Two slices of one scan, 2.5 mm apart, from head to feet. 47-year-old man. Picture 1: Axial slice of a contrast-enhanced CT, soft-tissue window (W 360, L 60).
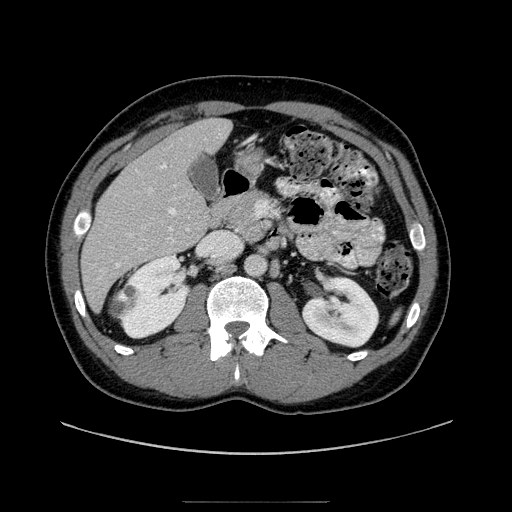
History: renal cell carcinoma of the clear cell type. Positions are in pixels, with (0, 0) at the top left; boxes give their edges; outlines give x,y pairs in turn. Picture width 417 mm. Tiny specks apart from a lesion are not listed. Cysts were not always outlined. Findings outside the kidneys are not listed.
| Finding | Details | Position |
|---|---|---|
| Region outlined for the tumor in the right kidney | – | outline (128,285,134,286,136,289,136,295,134,308,119,318,112,317,108,311,109,302,111,297,120,293,121,289,124,286) |
| Right kidney | 76 × 51 mm, averaging 170 HU | outline (174,256,180,263,181,278,189,287,183,307,165,329,141,338,130,337,118,319,134,308,137,289,131,284,123,286,145,263) |
| Left kidney | 63 × 55 mm | outline (341,276,354,280,366,291,378,310,375,329,361,345,354,347,329,341,311,331,303,319,302,310,306,302,331,277) |
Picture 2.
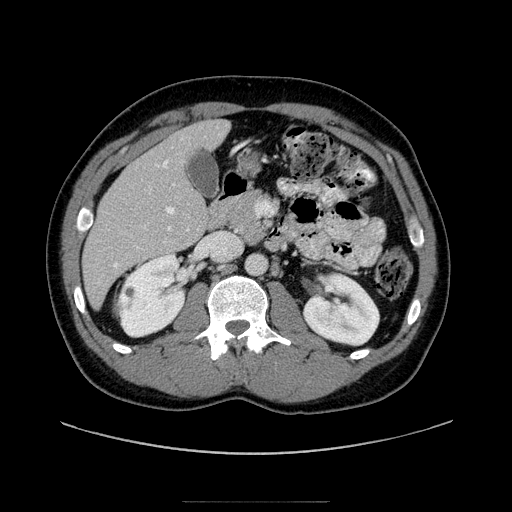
| Finding | Details | Position |
|---|---|---|
| Outer part of the region outlined for the tumor in the right kidney (part 1 of 2) | – | outline (116,300,121,307,119,313,116,315,113,314,112,310,113,303) |
| Outer part of the region outlined for the tumor in the right kidney (part 2 of 2) | – | box (left=124, top=286, right=134, bottom=297) |
| Right kidney | 76 × 52 mm, mean 170 HU | outline (174,255,179,262,178,278,184,291,184,300,180,311,167,326,158,331,138,337,127,335,120,323,118,315,122,306,117,300,125,279,135,268,160,256) |
| Left kidney | 66 × 55 mm | outline (343,274,362,286,378,310,378,325,365,343,354,345,332,341,313,331,305,320,304,307,322,275) |